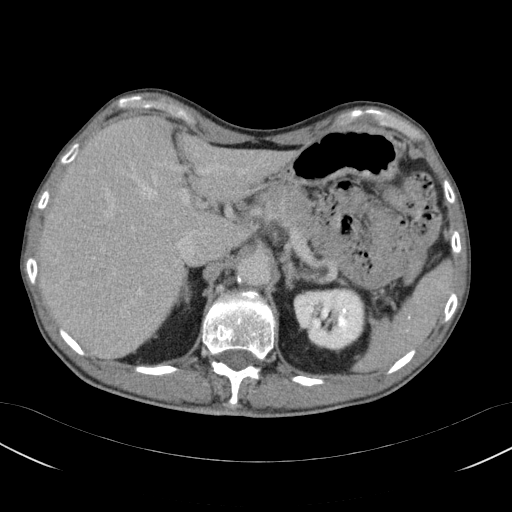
Picture 1: Axial slice of a contrast-enhanced CT, soft-tissue window.
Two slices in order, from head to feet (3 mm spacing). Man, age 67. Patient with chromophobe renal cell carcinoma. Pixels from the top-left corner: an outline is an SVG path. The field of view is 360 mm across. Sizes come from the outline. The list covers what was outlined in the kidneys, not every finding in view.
FINDINGS: The picture shows the left kidney, 5.4 cm in long axis; outline M336 288L355 291L364 304L365 323L362 333L350 345L339 350L317 346L309 340L295 317L293 302L295 295L310 290Z.
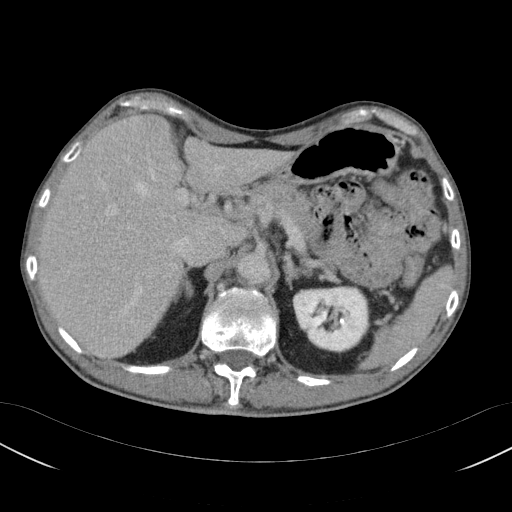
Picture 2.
FINDINGS: Left kidney: 5.8 × 4.9 cm; outline M348 286L357 288L367 300L369 325L367 332L356 346L345 351L338 352L317 347L308 339L296 320L292 303L295 293L304 289Z.